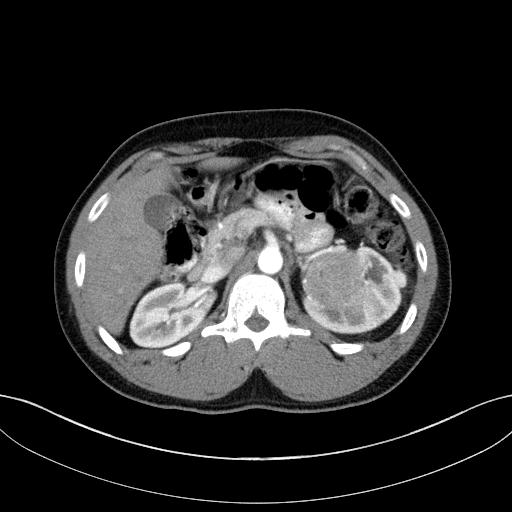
Picture 1: Arterial-phase CT, axial slice, soft-tissue window (W 350, L 50).
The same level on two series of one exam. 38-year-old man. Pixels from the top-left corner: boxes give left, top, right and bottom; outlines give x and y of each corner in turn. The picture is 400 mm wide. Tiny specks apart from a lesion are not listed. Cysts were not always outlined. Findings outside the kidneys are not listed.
The right kidney is seen (7.5 cm in long axis); <outline>179 282 206 293 215 293 215 299 203 321 178 341 163 347 142 347 133 342 130 334 133 312 139 300 151 290</outline>. Mass in the left kidney: 5.4 × 5.0 cm, mean 90 HU; <outline>335 249 355 252 363 269 365 296 362 307 346 315 319 307 307 294 303 283 303 274 310 262 319 254</outline>. The picture shows the left kidney, <outline>360 246 372 248 385 256 397 272 401 299 396 312 386 322 361 333 334 332 316 322 303 306 302 279 307 295 319 307 346 315 356 313 363 307 366 290 364 268 358 255 352 250</outline>.
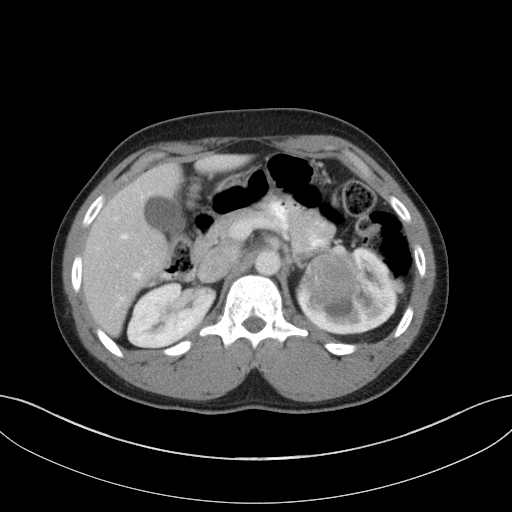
Picture 2: Axial slice of a venous-phase CT, soft-tissue window (W 400, L 50).
The right kidney is seen (7.7 × 4.5 cm, averaging 165 HU); <outline>171 282 180 283 183 289 206 287 214 291 215 298 202 322 178 341 164 347 139 347 128 339 127 329 133 307 147 292</outline>. The picture shows a mass in the left kidney (part 1 of 2), 5.3 × 4.6 cm, averaging 75 HU; <outline>331 249 350 252 358 270 359 293 352 299 351 309 345 314 325 312 311 299 301 283 308 261</outline>. Mass in the left kidney (part 2 of 2): 1.0 × 0.7 cm; <box>361 295 371 305</box>. Left kidney: about 145 HU; <outline>359 247 368 248 380 256 396 281 397 300 393 315 372 329 353 334 331 333 311 322 302 312 296 291 300 280 311 299 331 315 346 314 352 309 352 299 360 292 359 269 350 252</outline>.
The mass in the left kidney measures 90 HU on picture 1 (arterial phase) and 75 HU on picture 2 (venous phase).
Pathology of the mass in the left kidney: chromophobe renal cell carcinoma.